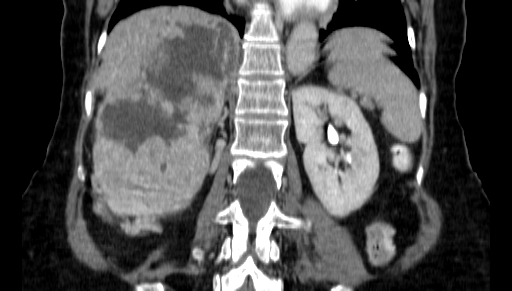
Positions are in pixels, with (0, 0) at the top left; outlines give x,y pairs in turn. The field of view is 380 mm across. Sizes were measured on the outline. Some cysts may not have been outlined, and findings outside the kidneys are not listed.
- Right kidney: 46 × 24 mm; outline (106,188,111,190,141,188,146,192,146,199,152,207,160,213,120,217,109,209,103,190)
- Mass in the right kidney: 159 × 94 mm; outline (203,16,216,16,225,20,235,30,238,38,237,66,234,80,225,91,221,114,212,126,205,141,209,151,208,169,190,203,182,209,162,213,152,207,147,199,146,192,141,187,111,189,106,187,102,190,103,195,94,171,92,156,94,125,98,111,107,101,124,96,142,77,152,46,156,43,157,30,166,20,186,22)
- Left kidney: 103 mm in long axis; outline (302,85,330,89,355,101,373,135,379,168,373,189,358,209,343,217,327,212,305,171,304,145,296,136,292,93)
Pathology of the mass in the right kidney: clear cell RCC.
Coronal reformat of a delayed-phase CT, soft-tissue window.